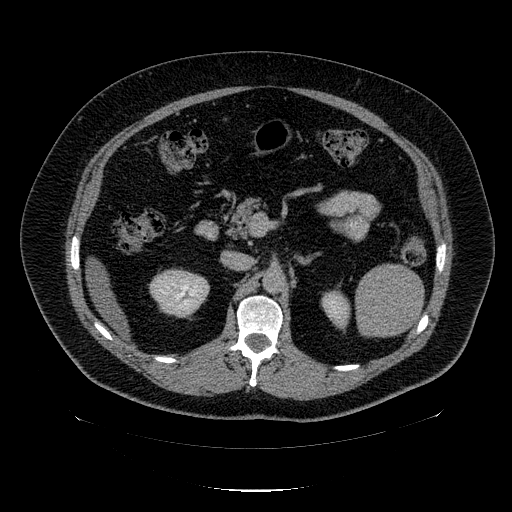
Picture 1: Axial slice of a contrast-enhanced CT, soft-tissue window (W 360, L 60).
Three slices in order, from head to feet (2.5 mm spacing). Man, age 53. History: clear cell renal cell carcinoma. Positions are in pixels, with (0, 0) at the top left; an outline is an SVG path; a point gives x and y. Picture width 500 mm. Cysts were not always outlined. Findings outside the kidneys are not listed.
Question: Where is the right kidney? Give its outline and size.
Answer: Outline M164 270H186L204 277L209 285L206 300L190 316L179 317L160 312L157 303L149 292V284L154 276Z, 60 × 47 mm, averaging 115 HU.
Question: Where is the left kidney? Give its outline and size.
Answer: Outline M330 290H339L348 300L350 309L349 319L345 329H339L334 326L321 306V298L323 293Z, 42 × 26 mm, about 100 HU.
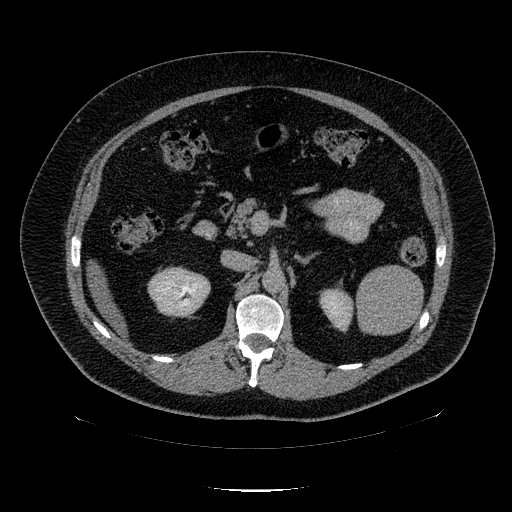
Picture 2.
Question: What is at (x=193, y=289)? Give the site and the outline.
Answer: Right kidney, 63 × 51 mm, about 115 HU; outline M180 266L202 274L210 283V292L201 306L190 316H166L158 312L147 288L148 281L159 270Z.
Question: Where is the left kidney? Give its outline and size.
Answer: Outline M339 287L352 297V318L346 332L332 327L319 303L320 290Z, 48 mm in long axis, about 105 HU.
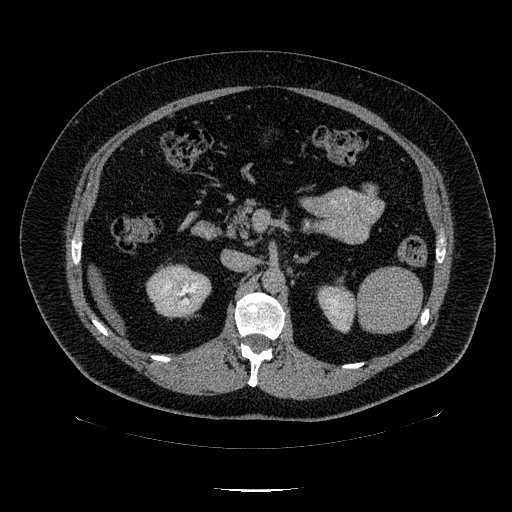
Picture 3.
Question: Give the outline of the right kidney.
Answer: Outline M168 264H184L208 277L210 293L193 315L170 318L154 310L145 284L160 267Z, 65 × 54 mm, mean 115 HU.
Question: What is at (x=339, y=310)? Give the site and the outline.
Answer: Left kidney, 53 × 35 mm, about 110 HU; outline M324 285L342 286L352 292L355 299V313L348 332H340L333 329L323 314L317 299V292L319 287Z.